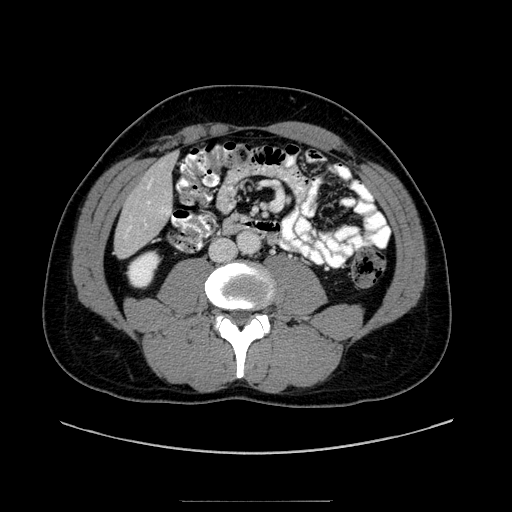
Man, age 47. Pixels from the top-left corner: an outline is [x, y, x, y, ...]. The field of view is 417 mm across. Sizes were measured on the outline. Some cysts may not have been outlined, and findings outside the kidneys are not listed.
FINDINGS: Right kidney: 35 mm in long axis, averaging 165 HU; outline [146, 251, 156, 251, 160, 257, 160, 261, 158, 265, 157, 269, 153, 279, 150, 285, 144, 288, 134, 287, 129, 283, 126, 273, 127, 267, 129, 262, 136, 256].
Contrast-enhanced CT, axial slice, soft-tissue window (W 360, L 60).